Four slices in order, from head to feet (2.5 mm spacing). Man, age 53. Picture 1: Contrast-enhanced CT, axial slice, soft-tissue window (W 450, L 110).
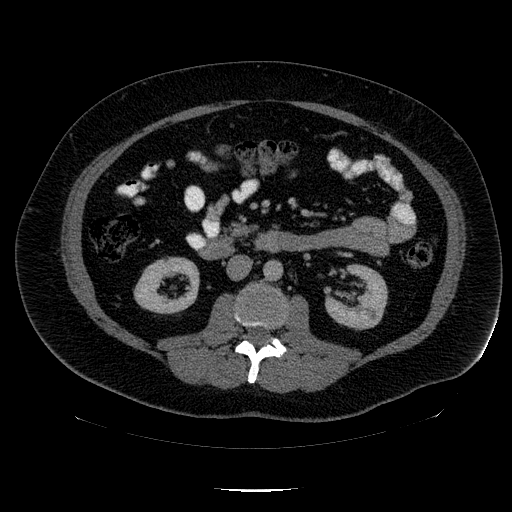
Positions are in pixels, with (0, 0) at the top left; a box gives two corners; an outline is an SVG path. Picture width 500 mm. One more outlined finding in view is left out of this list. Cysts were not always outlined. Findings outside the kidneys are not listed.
The picture shows the right kidney, 69 × 56 mm; outline M169 257H182L193 262L199 273L196 299L190 306L178 312L159 313L141 307L135 301V286L150 264L160 259L166 262Z. Left kidney: 66 × 64 mm; outline M351 264H360L376 270L385 281L388 291L381 320L367 329H354L339 324L329 315L324 305L327 290L330 288L347 293L355 291L357 295L362 293V287L350 284L353 281L359 282L357 277L349 273L343 277V271Z. The picture shows the edge of the cyst in the middle part of the left kidney, 8 mm in long axis; box x1=371 y1=310 x2=375 y2=318.
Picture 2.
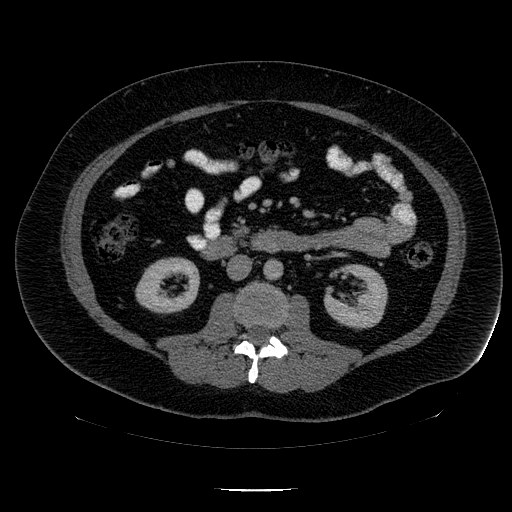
Right kidney: 67 × 56 mm; outline M169 257L190 260L198 271L199 284L196 297L190 306L168 313L153 312L141 306L136 299L135 288L146 267Z. Left kidney: 67 × 64 mm; outline M361 264L375 270L384 279L387 300L382 318L375 326L355 329L337 322L327 313L323 302L327 287L332 286V295L338 299V292L352 297V291L362 289L351 283L362 280L352 274L341 278L340 267Z.
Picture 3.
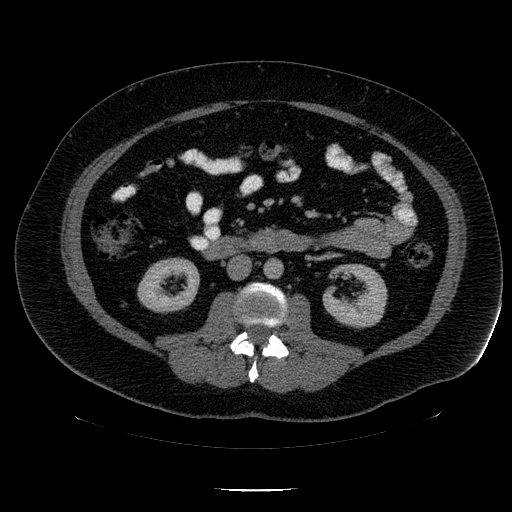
Right kidney: 65 × 53 mm; outline M170 257L190 260L196 267L200 279L196 294L190 305L183 309L162 313L154 312L142 305L137 295L138 284L151 264Z. The left kidney is seen (70 × 63 mm); outline M342 264H361L379 273L387 291L385 309L379 322L372 326L355 328L337 322L327 312L322 298L327 287L332 285L336 287L332 294L339 298L342 294L351 300L356 298L352 292L362 289L361 284L354 282V276L349 279L339 276L336 279H331L329 275L333 268Z.
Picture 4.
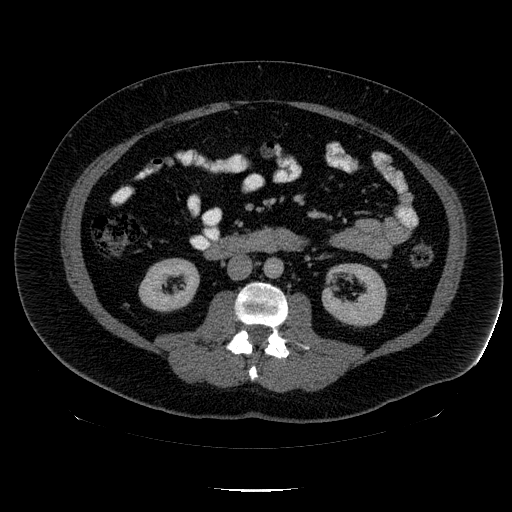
The right kidney is seen (63 × 51 mm); outline M171 258L189 261L199 275L198 286L190 302L178 309L162 312L141 302L138 289L150 266Z. Left kidney: 70 × 62 mm; outline M346 263L361 264L379 274L385 285L384 311L377 322L368 326H353L336 319L324 309L321 295L331 267Z.